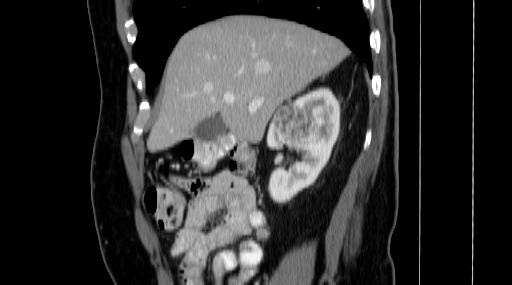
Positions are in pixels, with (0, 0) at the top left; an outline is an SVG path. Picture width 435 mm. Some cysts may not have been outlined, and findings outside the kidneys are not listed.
The picture shows a mass in the right kidney, 49 × 42 mm; outline M318 101L325 103L327 110L326 121L318 140L304 146H291L280 139L272 121L278 106L286 103H295L300 106L304 103H315Z. Right kidney: outline M314 88H329L340 106V127L328 161L313 184L288 201L277 202L271 198L268 190L272 171L277 167L286 169L290 166L288 156L293 161L301 156L290 152L287 146L269 149L268 126L271 121L280 140L290 147H305L319 140L327 121L325 103L317 100L300 105L293 101Z.
Pathology of the mass in the right kidney: clear cell renal cell carcinoma.
Sagittal reformat of a contrast-enhanced CT, soft-tissue window (W 400, L 90).